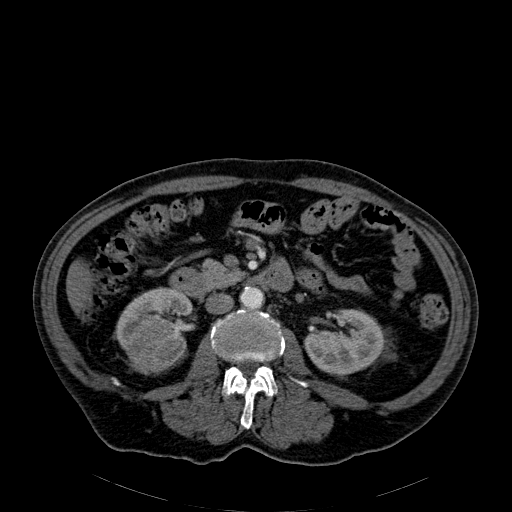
Picture 1: Axial slice of a contrast-enhanced CT (arterial phase), soft-tissue window.
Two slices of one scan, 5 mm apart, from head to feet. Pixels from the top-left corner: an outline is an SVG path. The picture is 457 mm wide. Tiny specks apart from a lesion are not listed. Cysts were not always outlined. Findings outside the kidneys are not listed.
The right kidney is seen; outline M157 287H167L183 293L192 305L191 317L186 321L189 323L188 330L184 333L185 354L176 365L167 369L181 351L182 336L170 321L157 315L142 319L130 335L125 351L115 333L124 307L141 293Z. Tumor in the right kidney: 5.4 cm in long axis; outline M157 316L170 321L176 327L181 336V349L165 370L159 373L145 374L130 365L126 352L130 334L142 319Z. The picture shows the left kidney, 7.1 cm in long axis; outline M339 309H356L368 314L381 328L383 344L380 354L370 365L345 375L321 370L309 357L304 345L305 338L315 328L333 332L339 329L347 334L346 329L340 327L335 318L329 320L335 327L324 322Z.
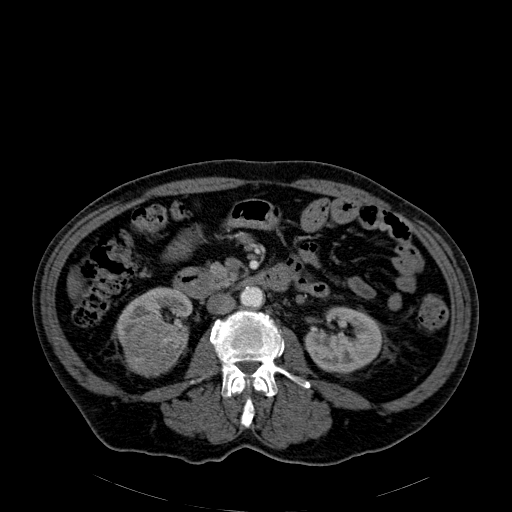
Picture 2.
A tumor in the right kidney is seen (5.7 × 5.2 cm); outline M156 315L176 329L181 338V349L175 365L158 376L148 377L127 369L123 346L126 335L140 319Z. The picture shows the right kidney, outline M167 287L183 293L190 299L192 311L186 319L189 328L186 347L181 355L182 338L172 324V319L169 323L155 314L140 319L126 335L123 344H120L115 325L119 315L132 299L150 289Z. The picture shows the left kidney, 6.9 × 6.0 cm; outline M334 307L351 308L365 313L376 321L381 334V347L375 358L346 373L320 368L305 345V337L313 326L335 334L339 331L336 321H332L334 328H329L324 318L325 312Z.
Tissue diagnosis of the tumor in the right kidney: clear cell RCC.